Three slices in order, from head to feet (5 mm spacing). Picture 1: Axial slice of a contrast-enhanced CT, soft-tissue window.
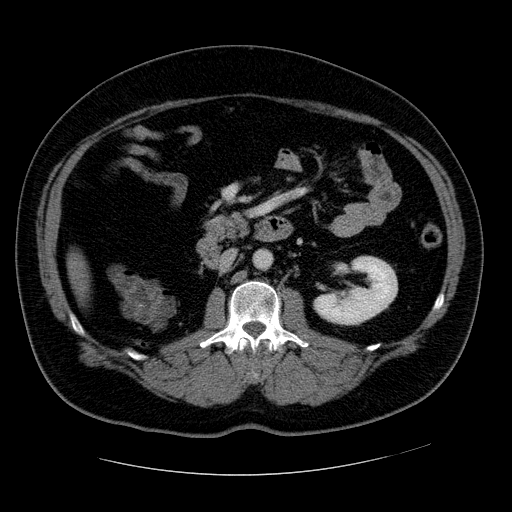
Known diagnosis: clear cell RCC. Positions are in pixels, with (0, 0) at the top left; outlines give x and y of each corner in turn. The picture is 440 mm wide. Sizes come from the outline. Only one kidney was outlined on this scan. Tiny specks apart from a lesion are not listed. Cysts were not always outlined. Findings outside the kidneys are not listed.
- Left kidney: 78 mm in long axis; <outline>363 255 383 259 393 268 398 286 394 300 386 309 359 325 334 324 321 318 313 309 313 299 324 292 320 289 322 285 334 290 343 290 347 285 340 282 344 279 354 285 366 286 363 278 365 274 348 273 342 277 337 274 344 264</outline>
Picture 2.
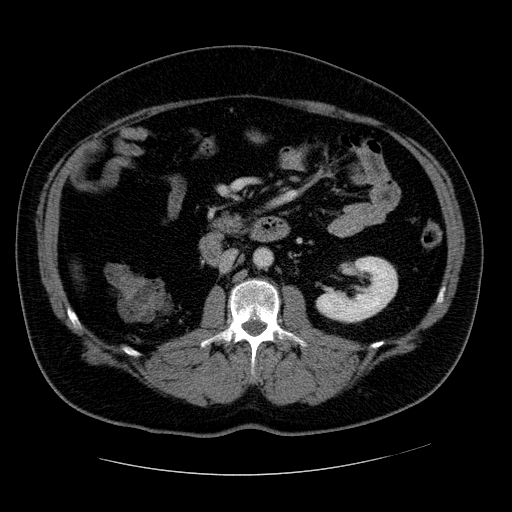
- Left kidney: 76 × 52 mm; <outline>372 256 383 258 394 266 398 281 397 290 387 306 374 316 359 322 345 323 327 318 318 312 315 301 323 292 323 285 346 291 350 297 354 290 350 285 362 284 355 276 341 273 341 264 356 258</outline>
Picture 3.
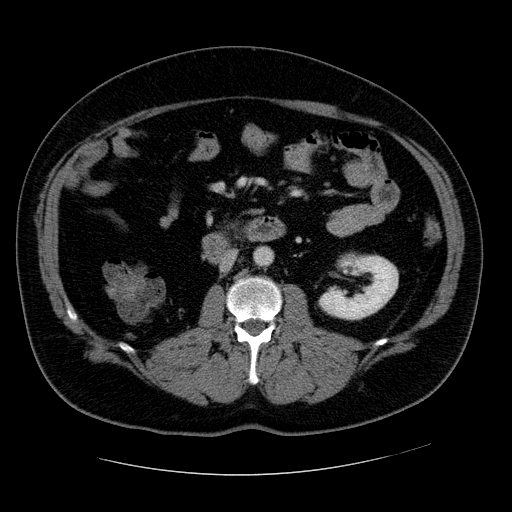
- Left kidney: 75 × 58 mm; <outline>353 251 386 258 398 271 398 286 394 296 379 311 364 318 348 320 321 311 318 300 328 286 337 285 346 289 349 297 359 290 359 285 370 283 365 277 346 275 339 271 343 278 332 277 333 272 337 271 335 264 340 255</outline>